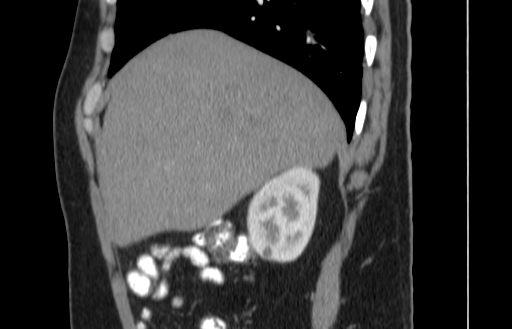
Contrast-enhanced CT (arterial phase), sagittal reformat, soft-tissue window.
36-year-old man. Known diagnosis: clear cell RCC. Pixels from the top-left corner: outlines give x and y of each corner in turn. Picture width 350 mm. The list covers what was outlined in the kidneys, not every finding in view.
- Right kidney: 7.1 × 4.8 cm; <outline>301 165 311 168 318 175 319 190 315 222 305 248 292 261 279 262 261 258 253 250 247 230 250 199 265 181 286 168</outline>